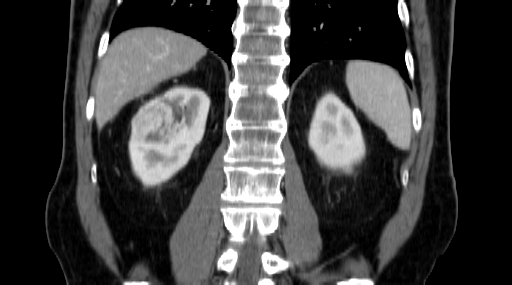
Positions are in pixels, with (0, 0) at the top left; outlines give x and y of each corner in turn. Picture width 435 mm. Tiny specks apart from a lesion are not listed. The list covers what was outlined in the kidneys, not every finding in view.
FINDINGS:
1. Mass in the right kidney: 45 × 40 mm; <outline>157 97 168 100 176 120 177 130 175 137 162 143 147 143 144 140 132 140 131 120 140 106 148 100</outline>.
2. Right kidney: <outline>175 85 200 88 210 101 203 138 193 149 189 161 175 175 160 184 148 186 142 184 132 171 128 151 130 136 133 140 148 144 163 144 171 140 178 131 177 120 170 102 159 95</outline>.
3. The left kidney is seen (72 × 46 mm); <outline>328 91 336 94 352 112 360 127 365 144 365 154 350 172 325 166 318 160 308 143 308 132 316 103</outline>.
IMPRESSION: Tissue diagnosis of the mass in the right kidney: clear cell renal cell carcinoma.
Contrast-enhanced CT, coronal reformat, soft-tissue window.